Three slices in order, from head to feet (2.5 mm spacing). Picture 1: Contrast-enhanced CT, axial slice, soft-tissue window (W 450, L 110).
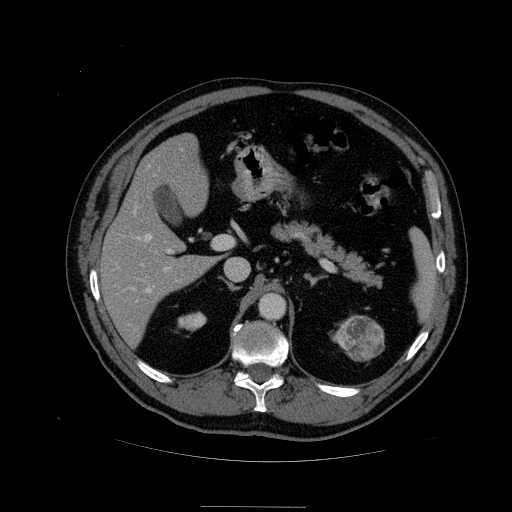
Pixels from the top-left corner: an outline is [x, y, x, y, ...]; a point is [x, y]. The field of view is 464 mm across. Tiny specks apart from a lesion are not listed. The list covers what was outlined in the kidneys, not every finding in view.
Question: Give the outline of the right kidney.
Answer: Outline [199, 311, 206, 317, 205, 324, 194, 331, 179, 328, 177, 326, 177, 319, 181, 315], 28 × 17 mm.
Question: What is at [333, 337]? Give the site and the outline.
Answer: Left kidney; outline [337, 329, 335, 335, 337, 342, 336, 343, 332, 339, 332, 336].
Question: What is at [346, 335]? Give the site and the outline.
Answer: Left renal mass, 46 mm in long axis; outline [352, 315, 366, 315, 383, 329, 384, 349, 367, 361, 356, 361, 349, 357, 336, 338, 340, 323].
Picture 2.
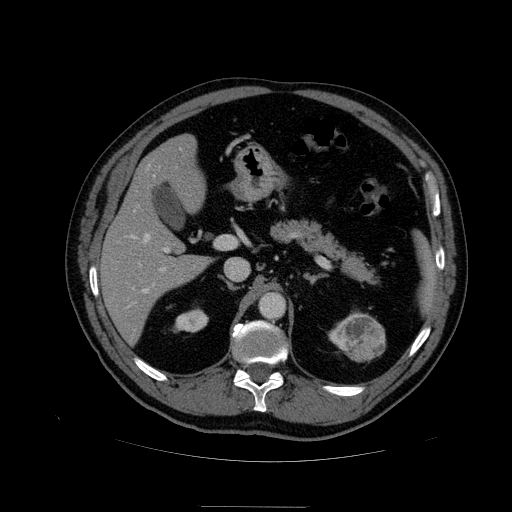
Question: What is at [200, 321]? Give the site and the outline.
Answer: Right kidney, 34 × 21 mm; outline [199, 308, 203, 310, 208, 316, 208, 322, 206, 326, 195, 332, 183, 330, 177, 331, 174, 329, 176, 316, 189, 310].
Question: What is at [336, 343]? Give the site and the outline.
Answer: Left kidney; outline [348, 315, 338, 324, 337, 333, 339, 348, 329, 340, 328, 333, 335, 324].
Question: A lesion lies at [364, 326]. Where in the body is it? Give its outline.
Answer: Left renal mass, 48 mm in long axis; outline [354, 313, 370, 315, 381, 324, 385, 332, 386, 346, 384, 352, 369, 361, 354, 361, 339, 347, 337, 333, 339, 324].
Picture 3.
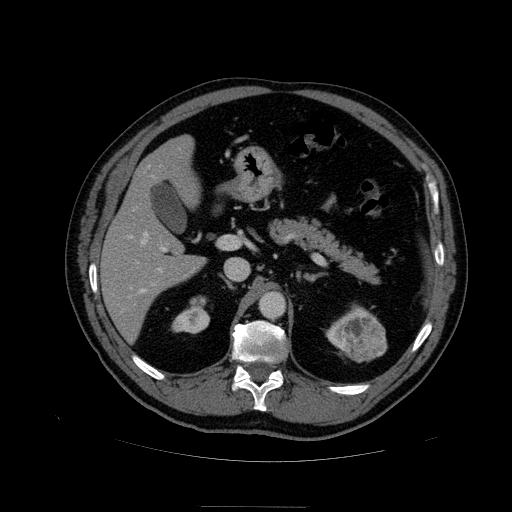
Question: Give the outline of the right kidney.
Answer: Outline [200, 295, 206, 297, 208, 300, 205, 305, 204, 308, 207, 310, 209, 317, 209, 322, 207, 328, 197, 333, 189, 333, 183, 331, 179, 332, 173, 332, 171, 328, 171, 324, 176, 315, 189, 305, 189, 301, 190, 298, 194, 296], 44 × 26 mm.
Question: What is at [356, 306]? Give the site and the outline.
Answer: Left kidney; outline [351, 303, 355, 303, 361, 305, 368, 311, 353, 312, 347, 315, 340, 324, 337, 336, 342, 351, 329, 343, 325, 335, 325, 331, 333, 320, 343, 314].
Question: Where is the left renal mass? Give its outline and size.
Answer: Outline [366, 311, 371, 313, 385, 328, 387, 346, 386, 352, 381, 356, 367, 362, 357, 362, 347, 357, 341, 348, 338, 337, 339, 327, 346, 321, 347, 315, 353, 312], 48 × 45 mm.
The left renal mass proved to be clear cell renal cell carcinoma.